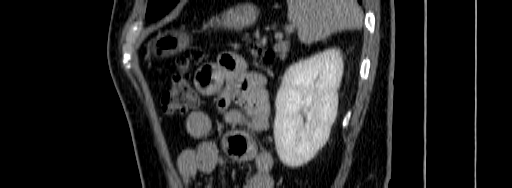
Sagittal reformat of a contrast-enhanced CT, soft-tissue window (W 400, L 90).
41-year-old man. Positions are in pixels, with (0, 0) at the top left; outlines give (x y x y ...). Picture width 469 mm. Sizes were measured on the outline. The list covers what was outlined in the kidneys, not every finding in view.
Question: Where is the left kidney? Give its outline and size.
Answer: Outline (325 49 339 49 342 54 343 73 336 118 327 141 304 165 294 168 284 165 275 149 273 129 275 99 282 76 289 65), 118 × 59 mm, mean 180 HU.